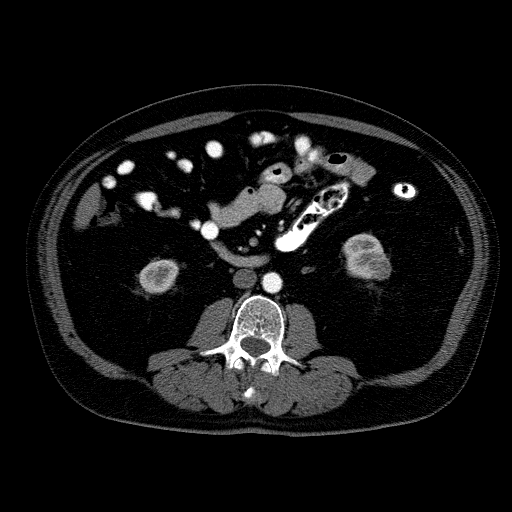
Picture 1: Axial slice of a contrast-enhanced CT, soft-tissue window (W 400, L 90).
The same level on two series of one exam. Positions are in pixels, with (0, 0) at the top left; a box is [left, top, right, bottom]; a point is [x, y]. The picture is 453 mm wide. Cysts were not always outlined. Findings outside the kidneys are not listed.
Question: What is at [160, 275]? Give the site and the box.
Answer: Right kidney, 3.8 × 2.9 cm; box [139, 259, 178, 293].
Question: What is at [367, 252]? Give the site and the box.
Answer: Left kidney, 4.3 cm in long axis; box [342, 233, 388, 279].
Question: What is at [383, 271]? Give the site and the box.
Answer: Region outlined for the tumor in the lower pole of the left kidney; box [373, 260, 391, 279].
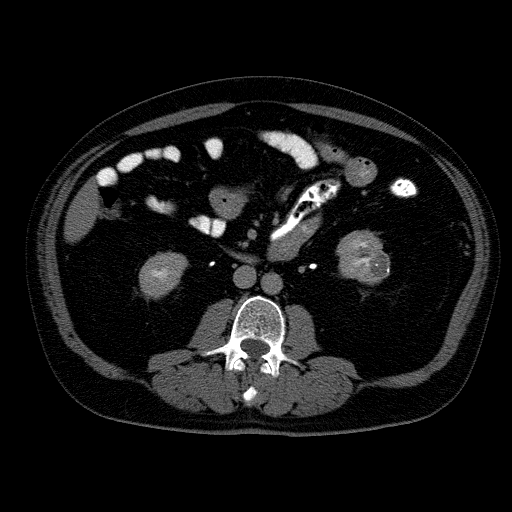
Picture 2: Axial slice of a contrast-enhanced CT (delayed phase), soft-tissue window (W 450, L 110).
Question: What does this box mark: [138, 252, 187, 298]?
Answer: Right kidney, 5.0 × 3.4 cm.
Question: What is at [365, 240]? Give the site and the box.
Answer: Left kidney, 5.3 cm in long axis; box [337, 230, 389, 284].
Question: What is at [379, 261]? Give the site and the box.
Answer: Region outlined for the tumor in the lower pole of the left kidney; box [369, 254, 388, 277].
Pathology of the tumor in the lower pole of the left kidney: papillary RCC.